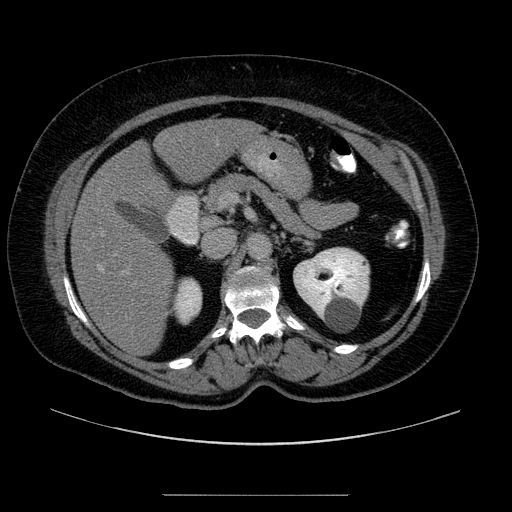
Picture 1: Axial slice of a delayed-phase CT, soft-tissue window (W 400, L 90).
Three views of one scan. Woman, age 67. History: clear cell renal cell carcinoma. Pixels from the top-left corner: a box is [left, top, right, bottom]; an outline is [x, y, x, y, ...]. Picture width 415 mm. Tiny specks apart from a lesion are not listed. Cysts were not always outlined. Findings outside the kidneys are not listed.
FINDINGS:
1. Right kidney: 40 mm in long axis, mean 150 HU; outline [190, 277, 198, 281, 201, 288, 202, 305, 198, 315, 188, 324, 183, 325, 175, 317, 172, 305, 179, 279].
2. Left kidney: 66 × 63 mm; outline [350, 248, 365, 256, 370, 272, 367, 297, 361, 311, 351, 299, 333, 296, 325, 306, 323, 321, 296, 292, 292, 278, 293, 269, 302, 261, 326, 249].
3. A cyst in the upper pole of the left kidney is seen (31 mm in long axis, averaging 20 HU); outline [335, 296, 342, 296, 351, 299, 358, 304, 360, 309, 360, 314, 357, 324, 354, 328, 345, 332, 339, 332, 329, 328, 324, 318, 325, 306].
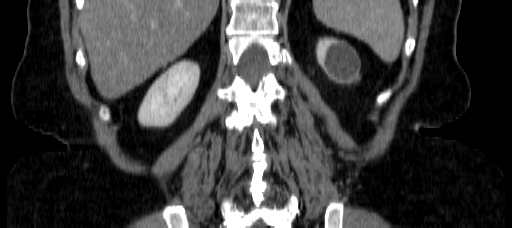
Picture 2: Coronal reformat of a delayed-phase CT, soft-tissue window (W 400, L 90).
FINDINGS:
1. The right kidney is seen (68 × 33 mm, about 175 HU); outline [188, 59, 196, 62, 200, 72, 191, 101, 169, 125, 156, 128, 152, 125, 142, 125, 138, 119, 138, 111, 149, 86, 175, 62].
2. Left kidney (part 1 of 2): mean 150 HU; outline [321, 37, 335, 37, 337, 41, 330, 43, 324, 55, 325, 72, 317, 61, 316, 44].
3. The picture shows the left kidney (part 2 of 2), box [354, 72, 358, 79].
4. A cyst in the upper pole of the left kidney is seen (35 × 29 mm, about 20 HU); outline [340, 40, 344, 40, 352, 47, 359, 59, 359, 67, 355, 76, 344, 82, 332, 79, 324, 64, 328, 47, 330, 43].
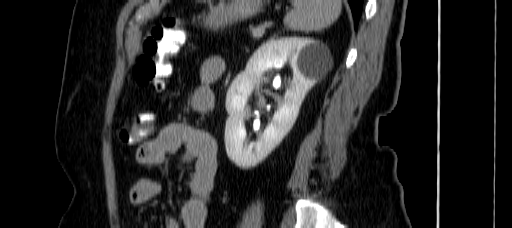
Picture 3: Delayed-phase CT, sagittal reformat, soft-tissue window (W 400, L 90).
FINDINGS:
1. The picture shows the left kidney, 122 × 61 mm; outline [271, 37, 313, 37, 315, 42, 306, 43, 298, 52, 295, 65, 305, 79, 315, 82, 304, 96, 293, 125, 278, 147, 257, 165, 249, 168, 235, 165, 226, 153, 224, 143, 225, 121, 228, 115, 225, 100, 230, 83, 243, 70, 254, 49].
2. Cyst in the upper pole of the left kidney: 35 × 30 mm, mean 25 HU; outline [318, 40, 328, 46, 332, 63, 330, 69, 317, 82, 303, 77, 296, 66, 296, 60, 302, 47, 307, 43, 314, 43].
Whole cyst in the upper pole of the left kidney: 31 × 30 × 35 mm (long axis, short axis, height); volume about 14 mL.